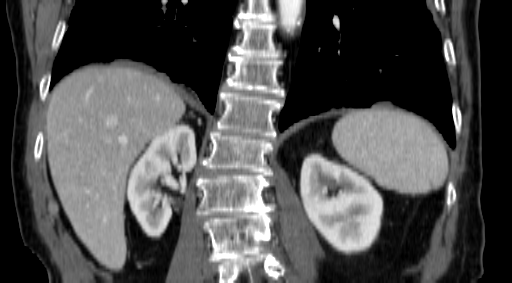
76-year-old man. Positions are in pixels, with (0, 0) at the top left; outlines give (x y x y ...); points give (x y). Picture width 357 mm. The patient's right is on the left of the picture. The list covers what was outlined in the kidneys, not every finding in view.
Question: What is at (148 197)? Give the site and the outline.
Answer: Right kidney; outline (186 125 195 133 196 160 190 170 183 174 173 169 172 174 179 183 176 188 170 189 164 185 160 187 163 192 171 194 174 200 172 214 165 231 154 239 143 232 130 210 127 195 128 179 133 165 153 139 173 126).
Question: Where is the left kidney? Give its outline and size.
Answer: Outline (321 154 330 160 345 165 368 179 380 194 383 205 378 235 367 249 345 253 336 249 308 218 300 191 301 165 307 155), 7.8 cm in long axis.
Coronal reformat of a contrast-enhanced CT, soft-tissue window.